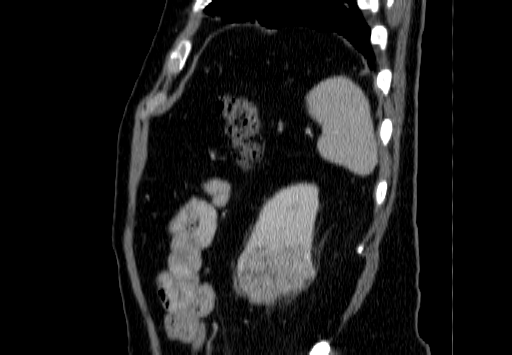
TECHNIQUE: Venous-phase CT, sagittal reformat, soft-tissue window (W 400, L 90).
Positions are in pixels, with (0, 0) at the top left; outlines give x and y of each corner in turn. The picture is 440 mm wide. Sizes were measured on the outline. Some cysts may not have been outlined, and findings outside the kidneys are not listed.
FINDINGS:
1. The picture shows a tumor in the left kidney, 7.3 × 5.5 cm; <outline>263 244 301 244 311 254 316 275 305 290 289 301 285 301 283 297 272 305 253 305 247 297 238 296 234 287 234 272 237 259 242 251</outline>.
2. The left kidney is seen (8.4 × 5.8 cm); <outline>292 183 316 184 319 208 314 222 311 251 300 243 263 243 244 249 264 201</outline>.
IMPRESSION: Tissue diagnosis of the tumor in the left kidney: clear cell RCC.